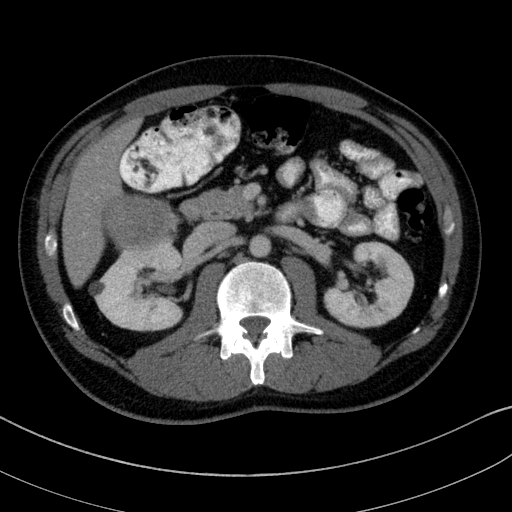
Picture 1: Venous-phase CT, axial slice, soft-tissue window (W 450, L 110), mean of 3 thin slices.
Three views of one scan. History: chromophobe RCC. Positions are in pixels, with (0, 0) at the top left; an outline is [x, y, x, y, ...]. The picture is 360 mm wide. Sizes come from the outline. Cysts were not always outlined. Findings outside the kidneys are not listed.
FINDINGS:
1. Right renal cyst: 13 × 9 mm; outline [98, 280, 105, 285, 105, 288, 100, 294, 93, 295, 88, 291, 88, 287, 92, 283].
2. The picture shows the right kidney, 73 × 63 mm; outline [172, 240, 181, 258, 182, 274, 172, 284, 174, 289, 173, 294, 178, 298, 178, 303, 182, 310, 181, 320, 167, 329, 151, 332, 133, 331, 112, 324, 101, 313, 94, 299, 94, 296, 100, 294, 106, 288, 105, 285, 99, 281, 100, 277, 117, 258, 119, 251, 146, 252, 162, 241].
3. Outer part of the right renal mass: 50 × 41 mm; outline [128, 195, 162, 200, 170, 206, 176, 220, 173, 237, 145, 251, 119, 250, 108, 233, 106, 213, 116, 199].
4. The left kidney is seen; outline [363, 242, 383, 243, 400, 254, 409, 266, 414, 283, 409, 300, 397, 317, 378, 326, 357, 327, 344, 324, 331, 316, 324, 305, 323, 296, 326, 288, 335, 285, 342, 277, 347, 278, 350, 289, 364, 294, 369, 303, 373, 301, 373, 283, 384, 273, 371, 261, 357, 270, 350, 267, 354, 261, 355, 246].
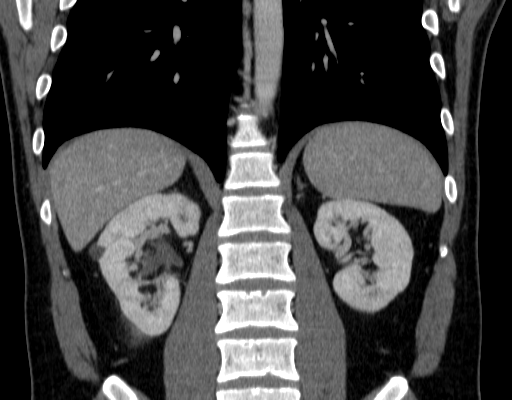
Picture 2: Contrast-enhanced CT (venous phase), coronal reformat, soft-tissue window (W 450, L 110).
FINDINGS:
1. Right renal cyst: 13 × 12 mm; outline [95, 243, 103, 246, 105, 248, 105, 251, 101, 257, 98, 259, 94, 259, 88, 251, 88, 249].
2. Edge of the right renal mass: 20 × 10 mm; outline [126, 320, 134, 325, 136, 328, 140, 329, 141, 332, 148, 336, 147, 338, 135, 343, 132, 343, 133, 337, 131, 335, 130, 328, 127, 325].
3. Right kidney: 104 mm in long axis; outline [158, 192, 179, 192, 198, 205, 201, 214, 198, 229, 195, 234, 186, 238, 179, 238, 173, 230, 170, 234, 164, 235, 165, 241, 170, 244, 179, 259, 178, 265, 172, 265, 171, 268, 172, 272, 178, 273, 180, 281, 180, 298, 169, 328, 159, 335, 150, 336, 136, 328, 122, 315, 115, 296, 106, 282, 104, 281, 99, 268, 98, 260, 106, 248, 96, 242, 104, 226, 111, 218, 134, 201].
4. The left kidney is seen (86 × 63 mm); outline [349, 198, 378, 205, 397, 218, 411, 239, 413, 256, 409, 281, 395, 298, 379, 311, 358, 311, 343, 302, 333, 287, 335, 275, 342, 265, 333, 252, 321, 247, 314, 233, 318, 209, 326, 201].
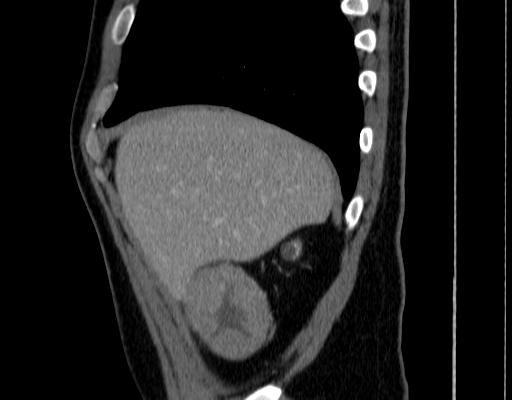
Picture 3: Sagittal reformat of a venous-phase CT, soft-tissue window.
FINDINGS:
1. A right renal mass is seen (70 × 58 mm); outline [214, 265, 236, 266, 265, 292, 270, 312, 268, 338, 245, 358, 225, 358, 212, 352, 200, 341, 188, 324, 183, 299, 193, 275, 200, 269].
2. A right renal cyst is seen (12 × 10 mm); outline [285, 243, 290, 243, 295, 248, 293, 257, 289, 259, 284, 258, 282, 253, 282, 246].
3. Right kidney: outline [297, 239, 301, 243, 301, 251, 298, 257, 292, 259, 296, 248, 290, 242].
Whole right renal cyst: 13 × 9 × 12 mm (long axis, short axis, height); volume about 0.7 mL.